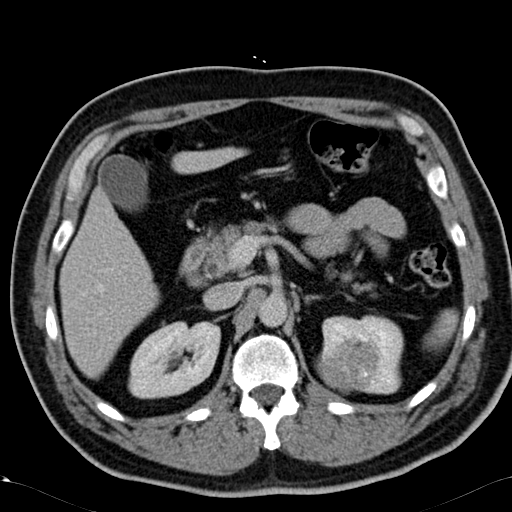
Picture 1: Contrast-enhanced CT, axial slice, soft-tissue window (W 350, L 50).
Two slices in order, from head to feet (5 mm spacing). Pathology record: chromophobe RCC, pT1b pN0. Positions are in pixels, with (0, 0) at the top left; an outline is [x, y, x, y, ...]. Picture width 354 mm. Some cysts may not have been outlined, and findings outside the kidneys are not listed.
| Finding | Details | Position |
|---|---|---|
| Right kidney | 7.7 × 4.8 cm, averaging 115 HU | outline [178, 321, 189, 326, 203, 321, 218, 325, 220, 332, 218, 353, 212, 371, 203, 382, 186, 392, 167, 397, 141, 398, 130, 393, 128, 386, 130, 363, 134, 352, 147, 336, 164, 325] |
| Mass in the upper pole of the left kidney | 4.5 × 3.5 cm, averaging 65 HU | outline [342, 343, 366, 343, 374, 348, 379, 357, 378, 370, 365, 391, 353, 389, 345, 394, 325, 384, 316, 368, 318, 357] |
| Left kidney | averaging 130 HU | outline [371, 315, 384, 317, 398, 325, 404, 344, 399, 362, 400, 384, 396, 392, 388, 394, 363, 392, 379, 371, 380, 357, 370, 345, 343, 342, 321, 353, 322, 323, 325, 318, 345, 316, 359, 319] |
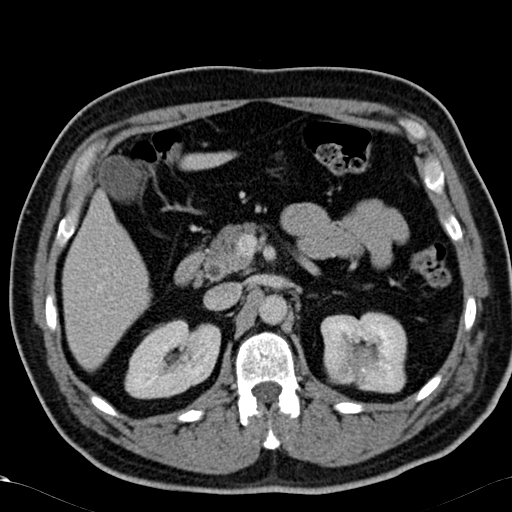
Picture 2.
| Finding | Details | Position |
|---|---|---|
| Right kidney | 7.7 cm in long axis, averaging 115 HU | outline [180, 319, 187, 321, 191, 331, 204, 323, 212, 324, 219, 330, 218, 354, 207, 379, 186, 391, 167, 397, 139, 398, 126, 392, 125, 378, 130, 357, 143, 337, 158, 325] |
| Outer part of the mass in the upper pole of the left kidney | 3.6 × 2.4 cm | outline [360, 347, 371, 351, 376, 360, 376, 366, 366, 381, 360, 383, 349, 380, 335, 383, 329, 381, 329, 372, 334, 370, 338, 362, 349, 352] |
| Left kidney | 7.3 × 5.9 cm, mean 120 HU | outline [368, 311, 383, 312, 397, 320, 404, 329, 407, 340, 404, 386, 398, 392, 382, 393, 366, 391, 354, 383, 339, 383, 350, 381, 360, 384, 366, 381, 375, 371, 377, 360, 370, 349, 360, 346, 349, 352, 328, 373, 323, 360, 324, 344, 320, 329, 321, 321, 326, 317, 335, 315, 348, 315, 358, 319] |